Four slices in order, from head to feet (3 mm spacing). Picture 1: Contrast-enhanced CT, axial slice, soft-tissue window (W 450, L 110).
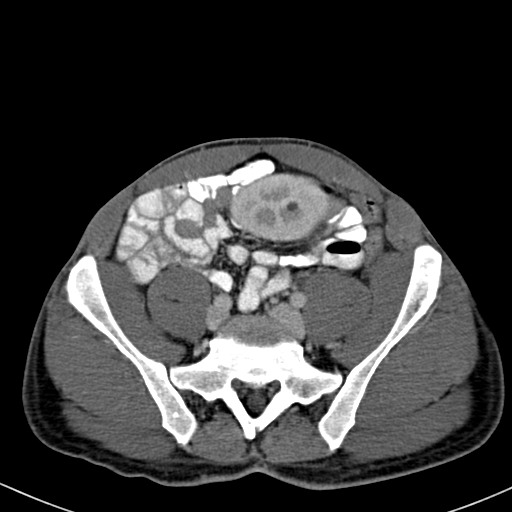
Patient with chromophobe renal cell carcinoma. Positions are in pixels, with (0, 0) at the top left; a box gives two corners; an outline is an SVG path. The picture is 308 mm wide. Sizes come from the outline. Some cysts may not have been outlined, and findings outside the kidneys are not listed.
Left kidney: 61 × 42 mm; outline M272 174H301L318 182L320 187L329 196V205L326 216L307 237L293 241H273L255 236L236 226L229 211L233 197L244 188Z. The picture shows a cyst in the left kidney, 8 × 6 mm; box x1=287 y1=202 x2=297 y2=211.
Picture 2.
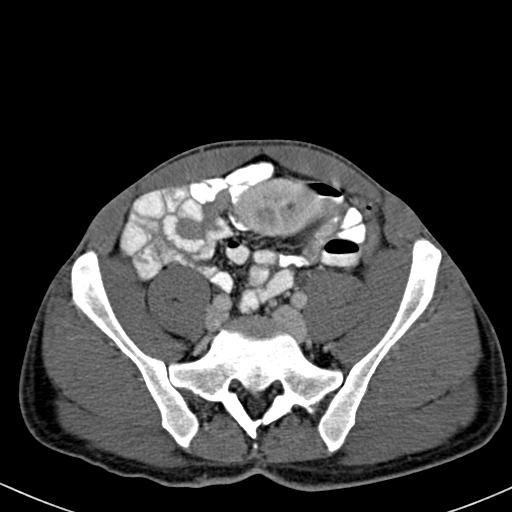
Left kidney: 54 × 36 mm; outline M270 178L302 179L307 181L312 190L323 197L324 207L322 216L296 235L286 237L264 236L250 230L236 211V203L245 193Z. A cyst in the left kidney is seen (4 mm in long axis); box x1=287 y1=203 x2=293 y2=208.
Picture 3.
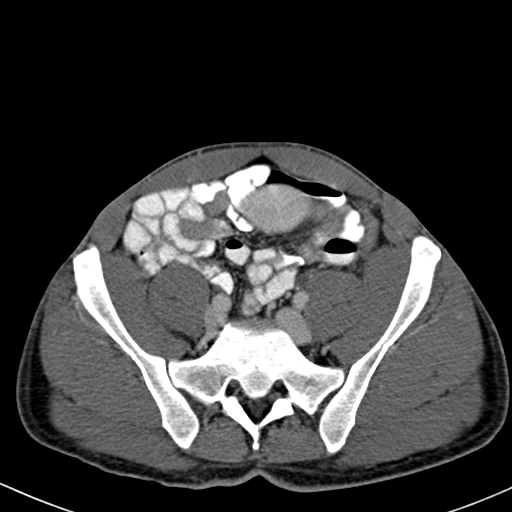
Left kidney: 42 × 31 mm; outline M267 184H287L312 196V211L306 220L291 231H260L245 214V208L258 189Z.
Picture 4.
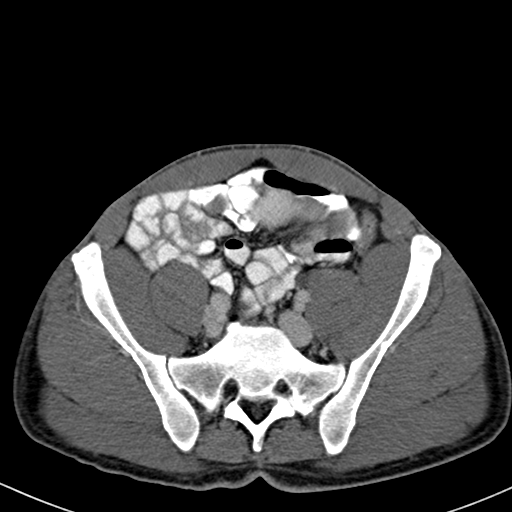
Left kidney: 31 × 25 mm; outline M270 187L286 189L301 196L303 212L286 225L267 228L260 225L257 217V207L260 197Z.